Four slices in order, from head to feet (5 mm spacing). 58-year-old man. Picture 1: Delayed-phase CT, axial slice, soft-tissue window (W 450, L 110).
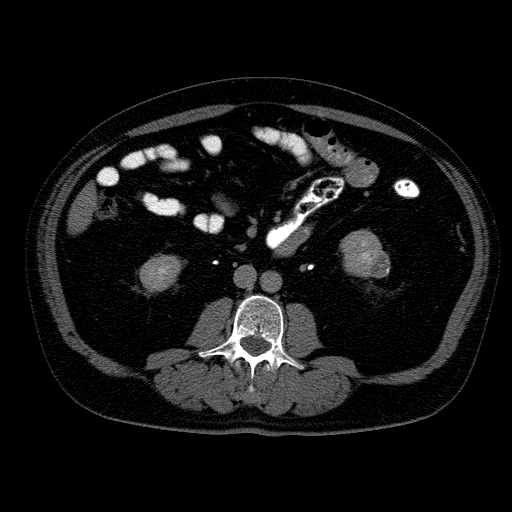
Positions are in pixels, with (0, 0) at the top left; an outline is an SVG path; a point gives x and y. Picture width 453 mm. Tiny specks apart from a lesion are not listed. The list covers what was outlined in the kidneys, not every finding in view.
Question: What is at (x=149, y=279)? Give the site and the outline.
Answer: Right kidney, 41 × 30 mm, mean 95 HU; outline M161 254L173 255L180 259V271L173 285L162 291L150 292L146 291L139 276V270L142 264Z.
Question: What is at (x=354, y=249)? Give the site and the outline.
Answer: Left kidney, 45 mm in long axis, mean 95 HU; outline M352 231H370L377 237L381 249L387 255L380 253L372 259L369 272L374 276L365 278L348 274L343 268V255L339 246L342 238Z.
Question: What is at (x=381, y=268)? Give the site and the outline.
Answer: Region outlined for the tumor in the lower pole of the left kidney; outline M380 254L386 255L389 261V268L387 275L376 277L370 273V268L376 261V256Z.
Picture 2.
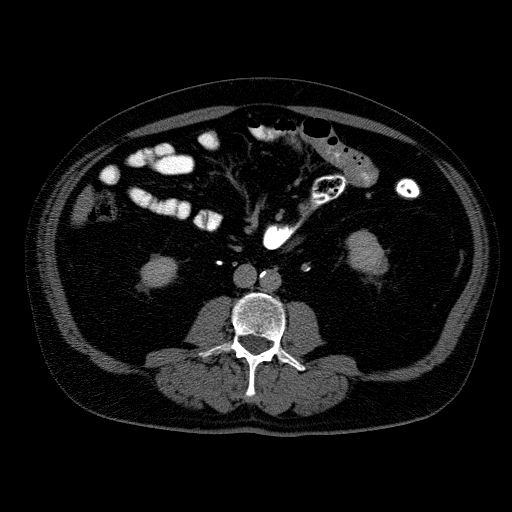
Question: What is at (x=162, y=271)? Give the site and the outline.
Answer: Right kidney, 35 × 26 mm, averaging 90 HU; outline M166 257L174 259L176 269L173 280L163 286H146L142 284V267L151 259Z.
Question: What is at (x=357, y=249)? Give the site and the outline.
Answer: Left kidney, 42 × 33 mm, averaging 90 HU; outline M366 230L374 235L383 250L384 255L377 258L372 269L374 274L355 269L348 263L349 251L346 241L350 234L356 231Z.
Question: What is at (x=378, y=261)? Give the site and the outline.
Answer: Region outlined for the tumor in the lower pole of the left kidney; outline M385 256L388 265L387 271L381 274H376L373 270L377 258Z.
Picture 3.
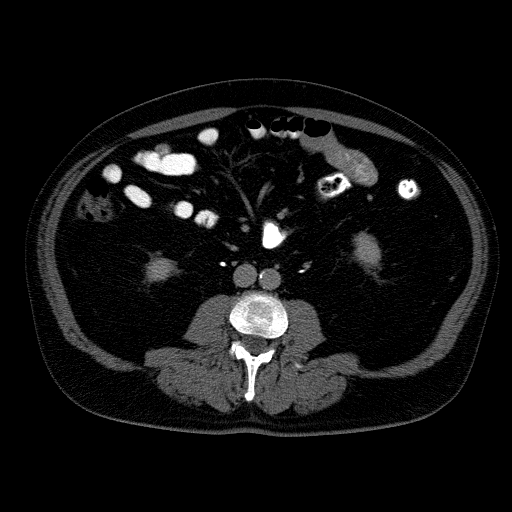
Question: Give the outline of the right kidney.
Answer: Outline M156 259H167L173 265V269L165 279L159 280H148L147 268L148 264Z, 26 × 19 mm, mean 80 HU.
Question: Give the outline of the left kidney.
Answer: Outline M360 232H364L374 237L380 250V258L375 265L366 266L354 256V251L356 248L353 239Z, 33 × 23 mm, averaging 75 HU.
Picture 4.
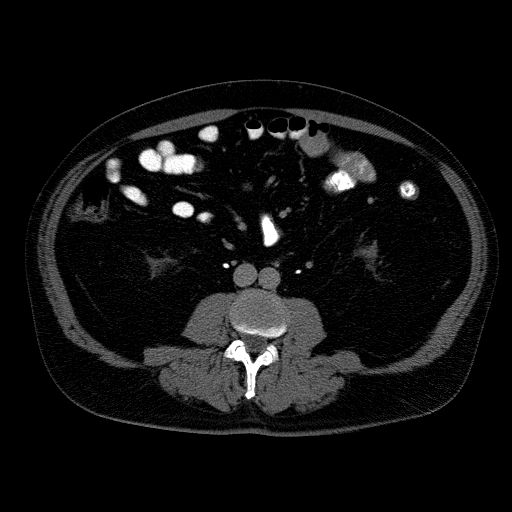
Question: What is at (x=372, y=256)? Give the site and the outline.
Answer: Left kidney, 14 × 12 mm, mean 25 HU; outline M374 245L376 250L374 258H368L361 252L362 249Z.
Tissue diagnosis of the tumor in the lower pole of the left kidney: papillary renal cell carcinoma.